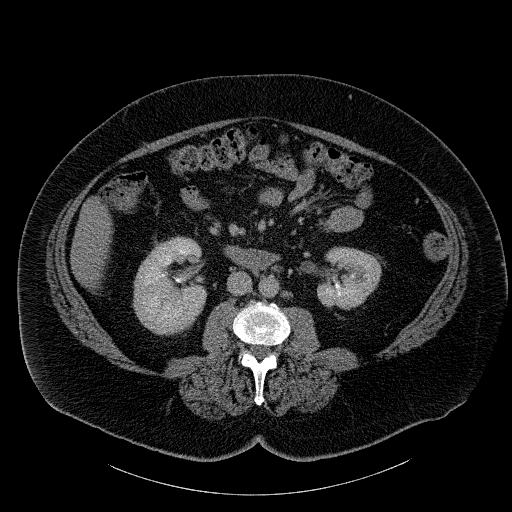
Picture 1: Contrast-enhanced CT (delayed phase), axial slice, soft-tissue window.
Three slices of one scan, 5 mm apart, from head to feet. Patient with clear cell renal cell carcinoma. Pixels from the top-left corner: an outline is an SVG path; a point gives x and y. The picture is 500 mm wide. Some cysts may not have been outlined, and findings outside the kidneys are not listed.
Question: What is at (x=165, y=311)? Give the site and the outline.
Answer: Right kidney, 100 mm in long axis; outline M171 237H189L196 240L201 250L203 265L197 272L203 277L205 302L189 328L170 335H160L144 327L132 304L135 276L141 261L154 244Z.
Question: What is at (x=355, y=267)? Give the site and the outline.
Answer: Left kidney, 70 mm in long axis; outline M332 247H351L374 256L379 262L381 273L377 286L358 306L348 309L334 305L327 307L317 296V286L322 281L320 271L323 268L331 267L324 256Z.
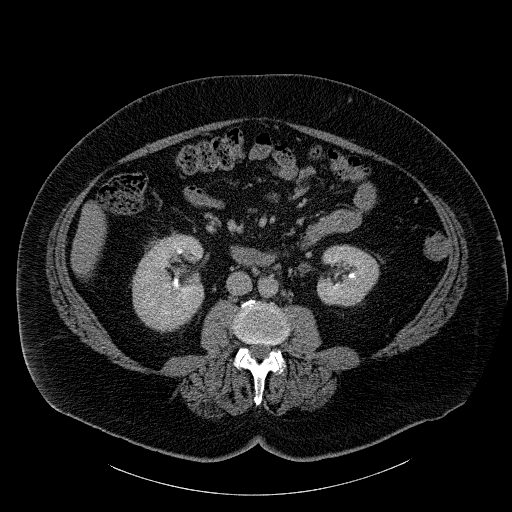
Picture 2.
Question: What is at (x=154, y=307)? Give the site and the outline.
Answer: Right kidney, 100 mm in long axis; outline M175 233L190 235L199 240L203 248V265L197 270L203 286V301L189 322L173 331L160 332L146 326L135 312L131 287L133 275L153 240Z.
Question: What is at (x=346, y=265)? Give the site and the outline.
Answer: Left kidney, 67 × 63 mm; outline M347 244L359 248L374 257L379 265L376 283L360 303L353 306L328 305L317 294L320 274L330 269L329 265L322 263L321 257L327 247Z.
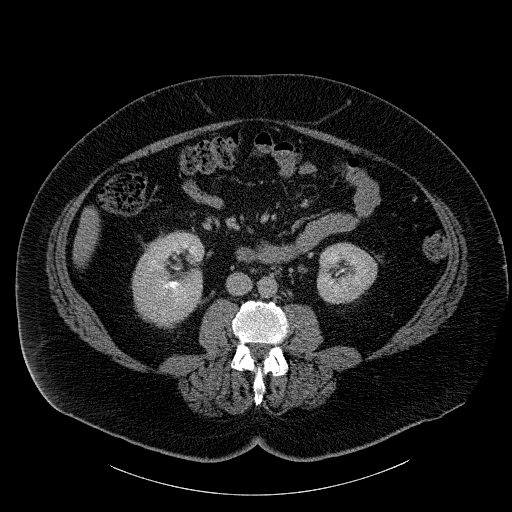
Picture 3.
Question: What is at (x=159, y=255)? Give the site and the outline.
Answer: Right kidney, 99 × 73 mm; outline M175 231H186L196 234L203 246L202 263L200 266L203 281L201 299L193 311L170 328L158 327L153 323L144 321L135 309L131 278L147 244L159 236Z.
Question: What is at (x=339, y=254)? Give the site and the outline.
Answer: Left kidney, 65 × 60 mm; outline M348 242L373 257L377 273L372 285L359 298L345 303H330L320 297L317 289L320 254L332 244Z.